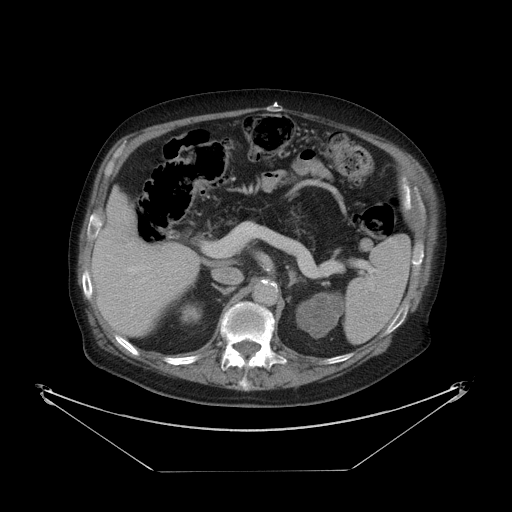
Picture 1: Venous-phase CT, axial slice, soft-tissue window (W 400, L 50).
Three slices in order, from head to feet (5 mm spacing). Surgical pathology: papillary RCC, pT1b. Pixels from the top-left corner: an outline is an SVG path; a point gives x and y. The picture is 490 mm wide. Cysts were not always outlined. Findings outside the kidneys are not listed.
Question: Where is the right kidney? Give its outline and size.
Answer: Outline M187 303H193L201 307L202 312L201 318L198 323L187 324L180 321V309L183 305Z, 2.4 cm in long axis, mean 35 HU.
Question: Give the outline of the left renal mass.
Answer: Outline M320 292H339L344 298V310L335 326L326 335L314 338L298 327L296 309L299 303Z, 5.3 × 3.9 cm, about 30 HU.
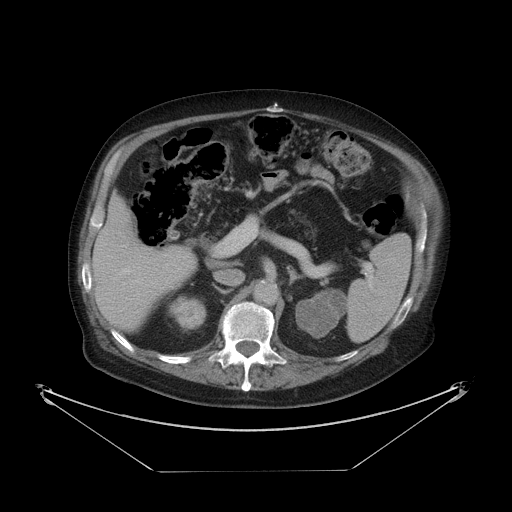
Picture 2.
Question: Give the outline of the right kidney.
Answer: Outline M180 296L200 300L204 305L206 314L204 321L196 328L183 329L177 323L173 317L169 314L168 310L170 303Z, 3.7 × 3.2 cm, about 80 HU.
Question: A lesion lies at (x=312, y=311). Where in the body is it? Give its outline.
Answer: Left renal mass, 5.5 cm in long axis, averaging 35 HU; outline M325 289H339L345 295V312L335 327L318 338L299 328L296 322V305L299 300L309 298Z.
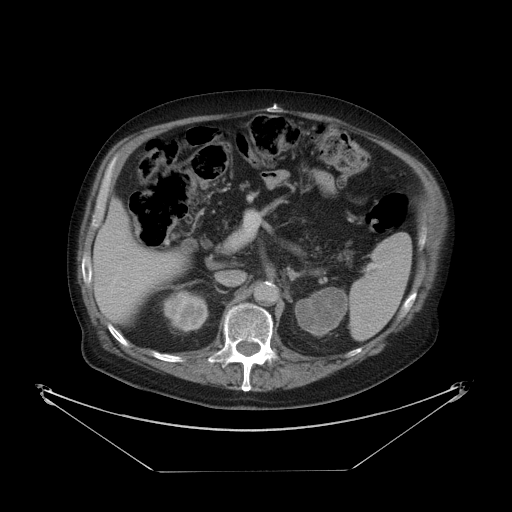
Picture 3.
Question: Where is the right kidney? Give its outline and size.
Answer: Outline M180 290L191 292L204 299L208 316L201 327L190 331H182L172 327L163 313L162 305L164 299L173 292Z, 4.6 × 3.8 cm, about 85 HU.
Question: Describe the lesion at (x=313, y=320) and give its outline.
Answer: Left renal mass, 5.5 × 4.2 cm, averaging 40 HU; outline M329 287L342 289L346 296V309L337 326L320 336L313 335L299 327L295 312L296 303L299 299Z.